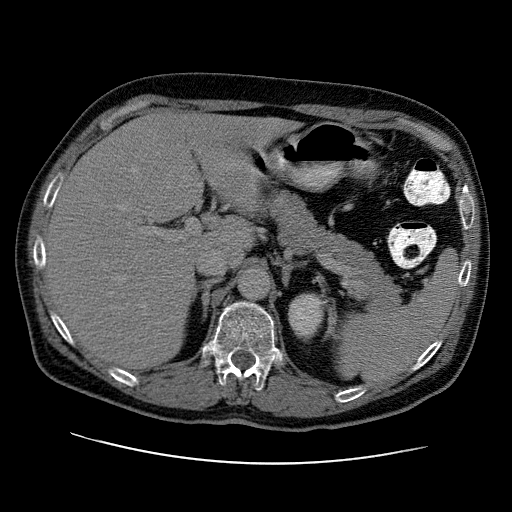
Picture 1: Axial slice of a delayed-phase CT, soft-tissue window (W 450, L 110).
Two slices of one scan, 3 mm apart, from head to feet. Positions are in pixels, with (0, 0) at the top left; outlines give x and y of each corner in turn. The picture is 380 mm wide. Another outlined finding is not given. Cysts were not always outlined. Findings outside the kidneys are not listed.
[{"finding": "left kidney", "details": "37 × 27 mm, about 140 HU", "outline": "<outline>315 293 326 302 323 317 312 338 304 341 297 337 289 323 288 308 290 301 299 294</outline>"}]
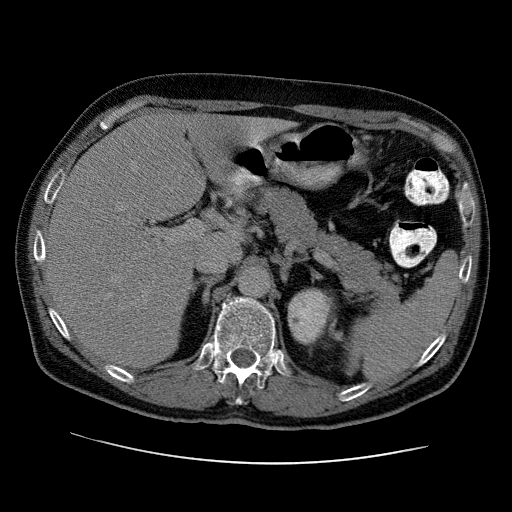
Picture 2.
[{"finding": "left kidney", "details": "44 × 34 mm, averaging 150 HU", "outline": "<outline>312 287 325 291 332 297 334 307 320 337 313 344 304 345 293 338 287 319 287 305 296 292</outline>"}]